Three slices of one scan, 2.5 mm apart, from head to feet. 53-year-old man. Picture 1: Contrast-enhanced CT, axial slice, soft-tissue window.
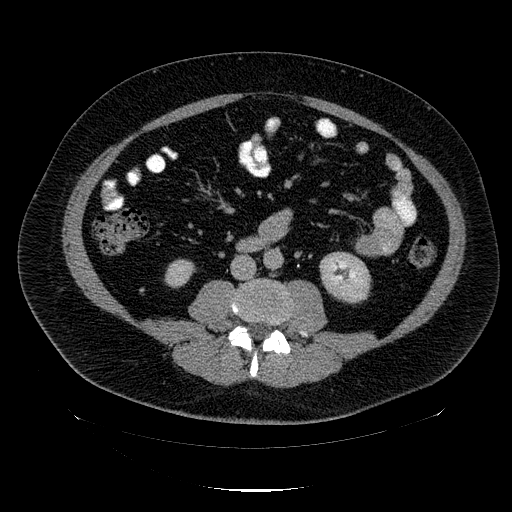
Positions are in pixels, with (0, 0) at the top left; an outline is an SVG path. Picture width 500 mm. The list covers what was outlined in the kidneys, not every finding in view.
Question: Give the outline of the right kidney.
Answer: Outline M180 259L189 260L193 264L194 271L186 283L181 286L173 287L165 283L164 276L168 264L174 260Z, 3.4 × 2.4 cm.
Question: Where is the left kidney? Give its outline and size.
Answer: Outline M341 251L352 254L362 260L369 271L371 279L369 294L367 299L360 302L351 303L343 302L331 296L323 286L320 276V261L323 257L332 252Z, 5.9 cm in long axis.
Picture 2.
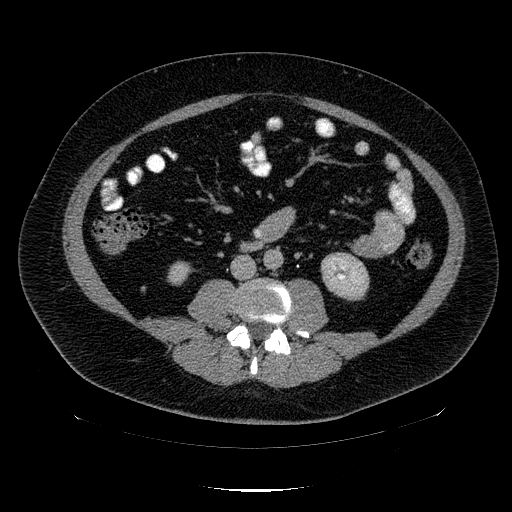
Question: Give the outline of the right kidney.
Answer: Outline M179 260L187 262L192 269L188 274L187 279L180 285H173L168 282L167 276L170 265Z, 2.8 × 2.1 cm.
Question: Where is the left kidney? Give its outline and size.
Answer: Outline M344 252L362 261L369 276V287L363 299L347 300L327 289L320 270L323 257L331 253Z, 5.7 × 4.3 cm.
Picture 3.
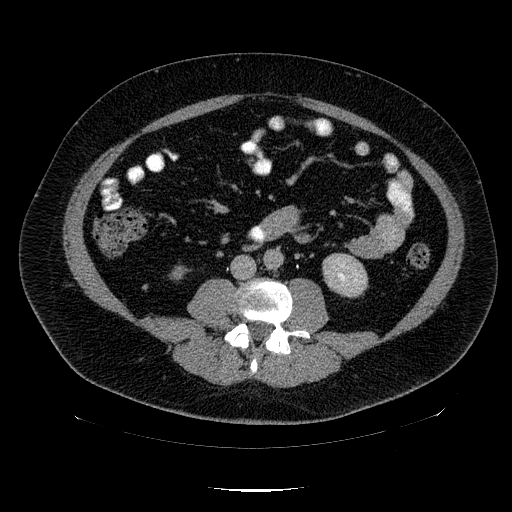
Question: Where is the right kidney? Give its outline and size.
Answer: Outline M182 265L187 267L188 270L184 274L182 279L176 280L170 279L169 274L174 266Z, 2.0 cm in long axis.
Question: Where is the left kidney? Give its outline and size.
Answer: Outline M334 253H344L359 260L368 278V286L362 296L354 298L340 296L329 289L323 280L322 262L326 256Z, 5.2 × 4.0 cm.